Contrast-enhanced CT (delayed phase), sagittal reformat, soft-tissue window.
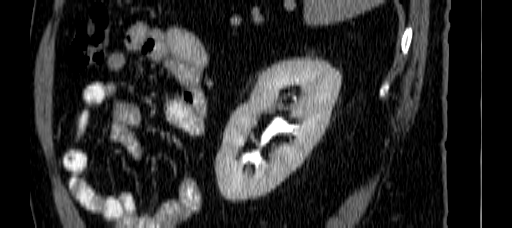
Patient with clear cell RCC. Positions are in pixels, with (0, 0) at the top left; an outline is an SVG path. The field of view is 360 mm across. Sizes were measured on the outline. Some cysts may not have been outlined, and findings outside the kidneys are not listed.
- Left kidney: 121 × 62 mm; outline M291 57H319L329 61L340 71L341 83L330 123L320 141L301 166L268 194L239 202L224 198L215 177V157L232 111L247 99L260 72L276 61H286Z